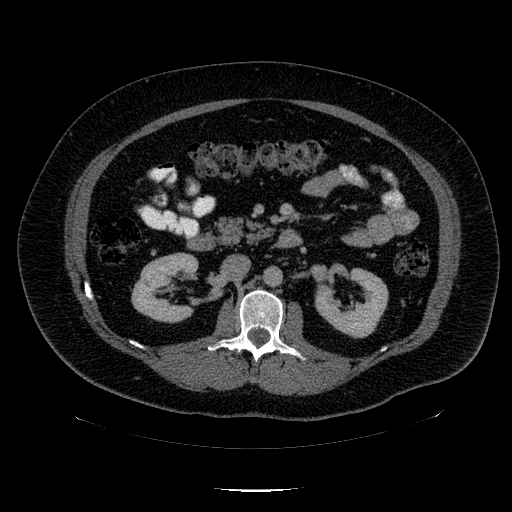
Picture 1: Contrast-enhanced CT, axial slice, soft-tissue window (W 450, L 110).
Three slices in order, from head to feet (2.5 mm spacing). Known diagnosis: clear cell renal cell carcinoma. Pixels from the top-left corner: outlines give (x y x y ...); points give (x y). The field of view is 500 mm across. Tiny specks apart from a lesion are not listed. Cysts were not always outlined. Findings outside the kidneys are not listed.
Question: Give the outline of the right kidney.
Answer: Outline (180 252 196 257 198 265 193 279 184 278 178 273 156 295 178 305 189 304 189 299 191 299 193 309 191 316 177 322 163 322 152 319 135 309 131 302 131 293 140 278 141 270 147 263 159 257), 78 × 66 mm, mean 135 HU.
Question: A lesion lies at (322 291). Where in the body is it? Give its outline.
Answer: Outer part of the left renal mass, 17 × 15 mm; outline (319 284 324 284 329 287 331 292 328 297 324 298 315 296 315 292).
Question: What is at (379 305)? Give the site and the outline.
Answer: Left kidney, about 130 HU; outline (354 268 367 270 379 277 388 292 385 309 374 332 361 338 353 338 335 329 320 316 314 305 314 294 324 299 329 297 332 290 325 284 331 283 336 291 334 296 340 299 343 306 349 304 350 293 354 300 364 302 360 286 342 276 346 270 349 272).
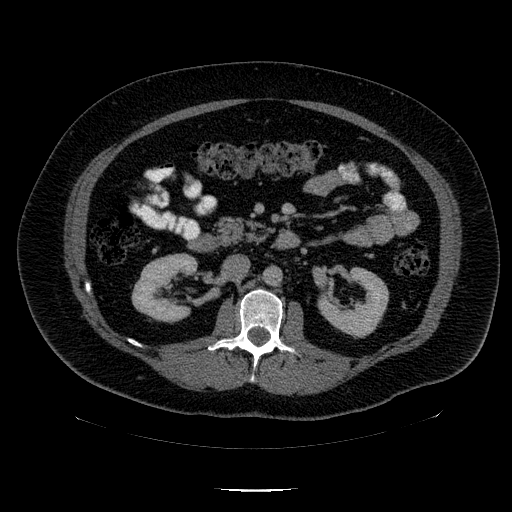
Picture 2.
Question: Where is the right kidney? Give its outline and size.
Answer: Outline (170 254 188 254 196 259 197 265 194 276 185 276 178 273 167 286 161 289 159 294 190 307 188 316 174 322 164 322 153 319 135 308 131 301 131 293 146 264), 76 × 65 mm, averaging 135 HU.
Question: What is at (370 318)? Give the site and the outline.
Answer: Left kidney, mean 125 HU; outline (354 267 372 271 384 281 388 291 388 302 382 319 373 332 357 338 335 328 324 318 317 306 320 292 329 287 333 288 333 296 343 304 349 304 350 297 353 300 363 300 364 290 358 283 348 283 343 277 345 271).
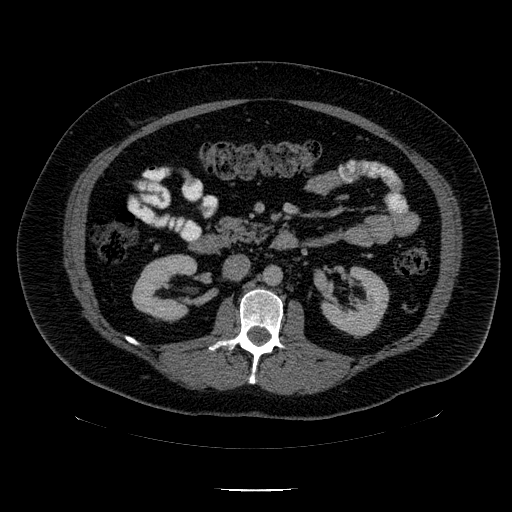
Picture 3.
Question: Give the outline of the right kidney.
Answer: Outline (183 254 196 262 195 273 191 276 172 277 167 286 156 293 163 299 186 300 187 314 171 322 136 309 131 294 144 266 158 258), averaging 135 HU.
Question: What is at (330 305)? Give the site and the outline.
Answer: Left kidney, mean 120 HU; outline (355 266 371 270 378 275 389 293 388 303 379 326 359 337 330 324 320 307 323 294 330 289 333 295 344 306 350 306 347 304 350 302 348 297 350 293 355 297 364 298 361 287 350 287 343 279 350 267).